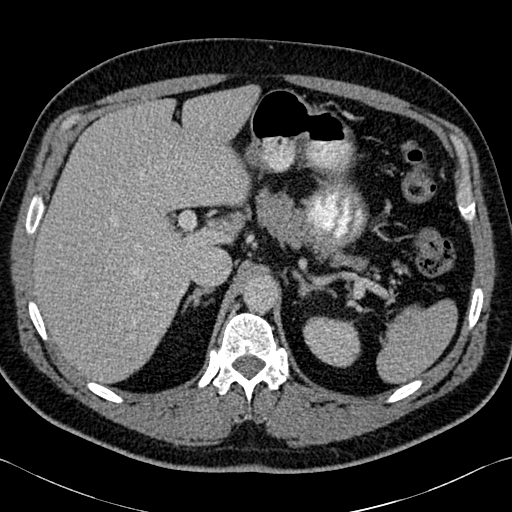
TECHNIQUE: Axial slice of a contrast-enhanced CT, soft-tissue window (W 350, L 50).
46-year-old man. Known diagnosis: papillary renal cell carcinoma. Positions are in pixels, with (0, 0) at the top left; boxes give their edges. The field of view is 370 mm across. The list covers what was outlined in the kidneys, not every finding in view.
FINDINGS: The picture shows the left kidney, 4.5 × 3.4 cm; box (left=303, top=317, right=359, bottom=366).